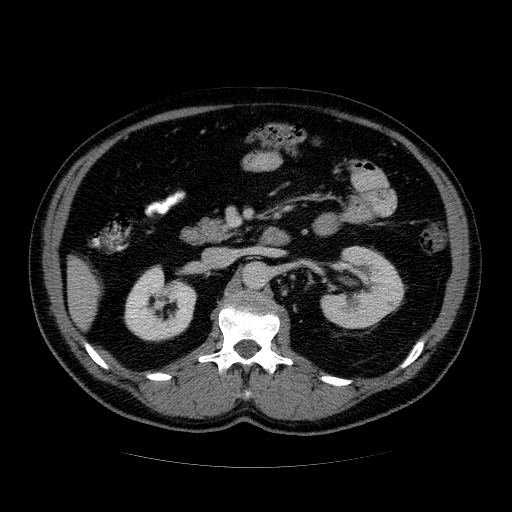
Picture 1: Contrast-enhanced CT (venous phase), axial slice, soft-tissue window (W 400, L 90).
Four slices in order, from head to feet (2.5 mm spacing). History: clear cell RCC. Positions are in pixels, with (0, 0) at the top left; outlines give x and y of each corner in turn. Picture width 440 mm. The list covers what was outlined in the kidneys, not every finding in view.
- Right kidney: 67 × 59 mm; <outline>158 264 161 266 165 283 180 280 195 290 196 297 192 318 185 331 170 339 152 341 141 339 130 332 125 323 124 315 127 296 136 281 144 271</outline>
- Left kidney: 75 × 71 mm, mean 125 HU; <outline>357 245 379 252 393 264 404 285 401 305 377 323 363 328 346 328 326 319 319 301 327 292 326 283 328 281 338 288 332 292 333 294 354 292 362 288 360 283 351 286 342 283 338 278 340 276 356 280 357 277 346 271 340 272 333 268 342 249</outline>
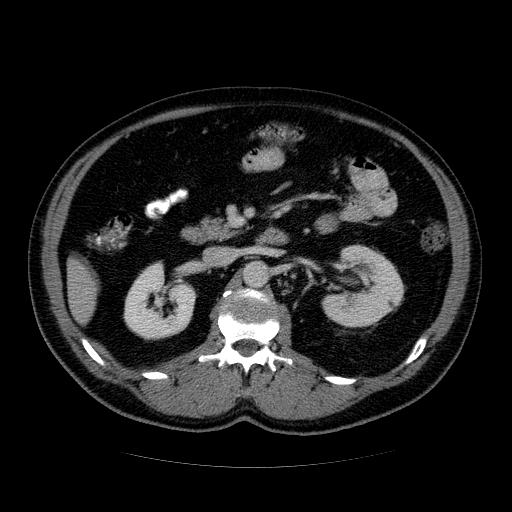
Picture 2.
- Right kidney: 69 × 60 mm; <outline>160 261 163 265 165 284 174 278 181 278 194 289 195 302 188 325 180 332 161 339 145 339 128 329 123 317 127 292 141 270 149 264</outline>
- Left kidney: 74 × 70 mm; <outline>362 244 379 251 394 264 404 285 400 305 396 307 393 302 388 301 388 305 395 310 372 325 354 327 340 325 326 317 321 304 326 294 341 291 327 290 326 287 330 282 341 285 349 292 357 292 363 286 360 283 345 284 336 277 348 276 352 273 348 269 340 272 334 266 339 259 341 248 347 245</outline>
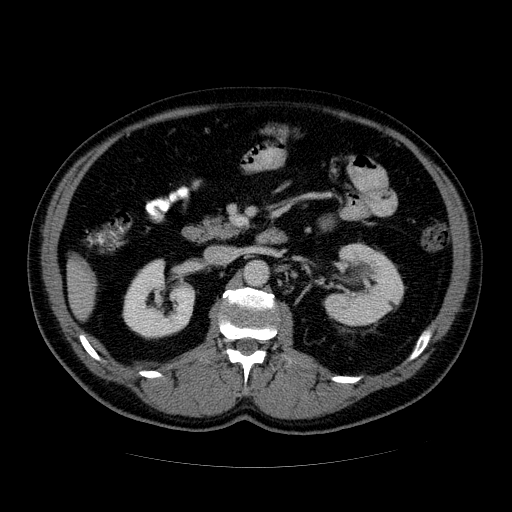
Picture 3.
- Right kidney: 70 × 61 mm; <outline>155 259 162 259 164 261 163 274 167 287 162 304 165 308 165 313 172 308 168 296 170 285 177 280 168 281 171 271 192 285 195 298 187 325 172 334 149 339 133 332 126 324 122 315 124 297 138 271</outline>
- Left kidney: 73 × 70 mm; <outline>362 243 383 252 396 265 404 286 400 304 396 305 392 300 388 301 388 304 393 309 368 325 344 325 329 318 323 304 326 296 341 291 334 287 328 288 331 281 351 291 358 291 363 287 361 284 347 284 332 277 333 274 340 272 335 264 339 259 340 248 347 244</outline>
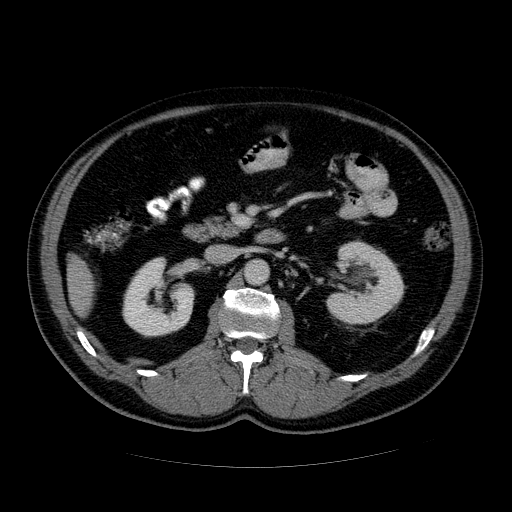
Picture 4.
- Right kidney: 71 mm in long axis; <outline>160 257 166 260 166 279 167 271 171 268 179 276 167 282 162 296 166 312 172 307 168 292 171 286 181 281 193 288 194 302 188 322 181 329 160 336 146 337 125 322 122 315 123 298 135 271 148 261</outline>
- Left kidney: 73 mm in long axis; <outline>353 241 364 242 383 251 396 264 404 289 398 305 381 318 367 324 351 325 332 318 327 310 326 300 330 293 339 291 330 285 331 281 334 284 341 283 349 289 359 289 355 284 332 278 331 275 333 271 339 271 335 263 340 245</outline>